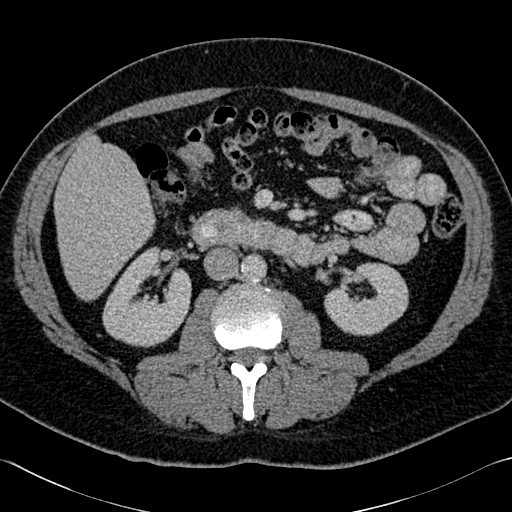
Picture 1: Contrast-enhanced CT, axial slice, soft-tissue window (W 350, L 50).
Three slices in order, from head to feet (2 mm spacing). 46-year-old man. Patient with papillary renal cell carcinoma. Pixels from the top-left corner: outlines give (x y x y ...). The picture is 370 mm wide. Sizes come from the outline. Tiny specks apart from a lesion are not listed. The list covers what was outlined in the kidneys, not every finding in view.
FINDINGS:
1. The picture shows the right kidney, 73 × 58 mm, averaging 100 HU; outline (156 248 159 254 156 271 141 283 135 298 155 296 159 302 162 301 163 290 172 271 180 269 188 275 191 283 189 305 183 321 166 340 152 346 135 346 107 332 103 313 122 273 141 253).
2. The picture shows the left kidney, 62 mm in long axis, about 100 HU; outline (366 263 383 264 399 272 405 281 408 292 407 308 399 319 379 332 361 335 342 330 326 311 325 295 345 282 350 296 359 300 371 297 375 293 371 285 364 279 355 278 356 269).
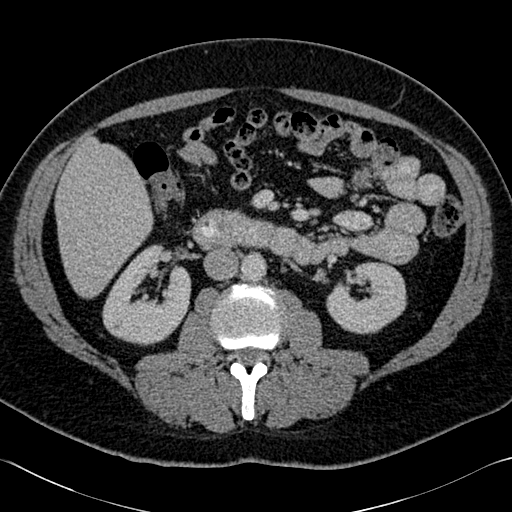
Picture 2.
FINDINGS:
1. Right kidney: mean 100 HU; outline (161 246 162 256 155 272 143 279 131 300 145 297 148 300 156 298 161 302 162 292 175 266 184 268 190 279 188 306 179 324 164 339 151 344 133 343 107 330 103 319 103 309 113 284 137 255 149 247).
2. The left kidney is seen (60 mm in long axis, averaging 100 HU); outline (365 263 388 265 399 271 404 280 406 303 402 313 374 332 359 333 341 328 332 319 326 305 327 297 335 284 340 281 345 281 350 275 351 279 346 282 350 295 358 300 369 298 372 294 369 282 354 278 353 270 356 266).
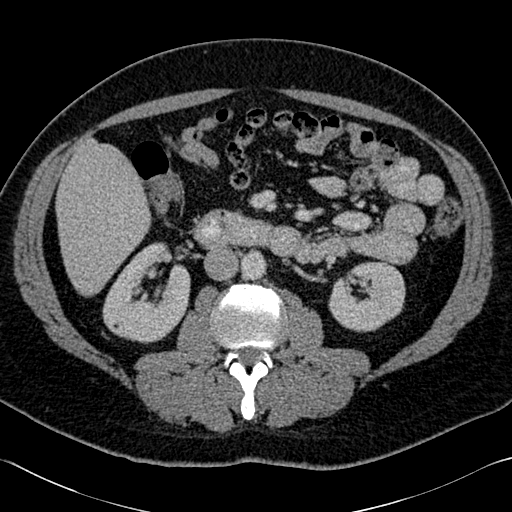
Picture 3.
FINDINGS:
1. Right kidney: 74 mm in long axis, about 100 HU; outline (162 243 166 246 169 258 160 259 141 279 139 290 133 298 138 300 144 297 153 299 156 290 165 284 173 265 182 266 186 269 190 282 187 305 180 320 165 336 150 341 131 339 113 332 107 326 103 316 103 307 113 283 135 255 149 245).
2. The picture shows the left kidney, 58 mm in long axis, averaging 95 HU; outline (374 262 387 264 399 271 404 281 405 296 401 310 395 317 375 329 364 331 348 328 333 316 329 306 333 285 353 267).